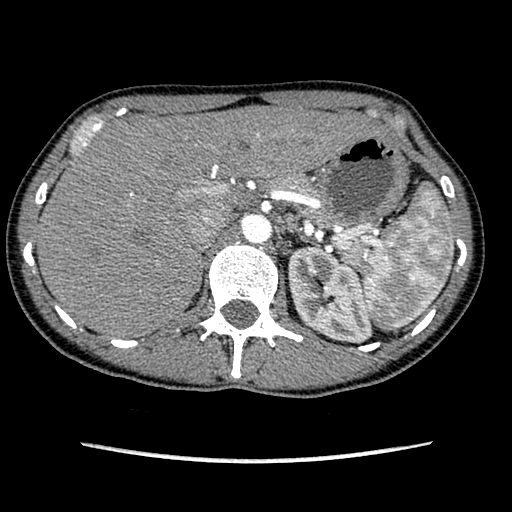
Contrast-enhanced CT (arterial phase), axial slice, soft-tissue window (W 350, L 50).
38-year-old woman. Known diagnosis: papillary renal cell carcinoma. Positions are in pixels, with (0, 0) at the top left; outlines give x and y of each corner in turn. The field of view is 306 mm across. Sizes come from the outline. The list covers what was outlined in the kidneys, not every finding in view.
The picture shows the left kidney, 68 × 43 mm; <outline>306 247 320 248 341 264 352 268 358 278 370 327 367 338 357 343 332 339 301 320 290 289 289 262 292 253</outline>.